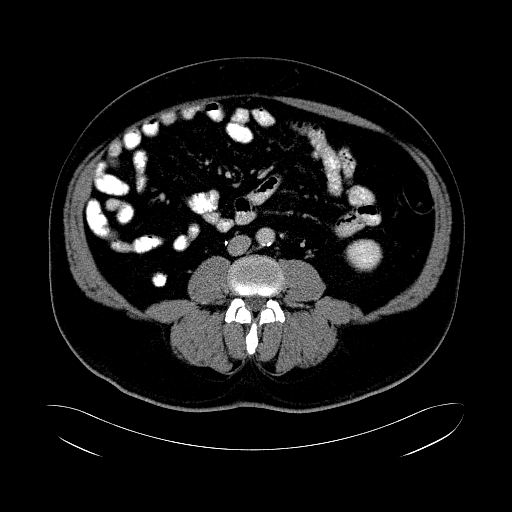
Picture 1: Venous-phase CT, axial slice, soft-tissue window.
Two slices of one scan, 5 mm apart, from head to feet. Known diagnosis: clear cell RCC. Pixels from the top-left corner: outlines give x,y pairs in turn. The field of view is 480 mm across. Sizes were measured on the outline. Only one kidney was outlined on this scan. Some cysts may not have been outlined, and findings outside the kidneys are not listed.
The picture shows the left kidney, 35 mm in long axis; outline (359,239,370,239,377,242,381,248,381,259,374,269,369,271,360,271,350,265,346,260,345,251,350,242).
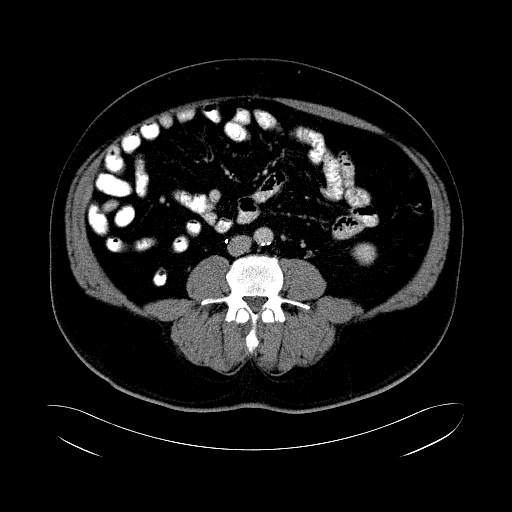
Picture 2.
The picture shows the left kidney, 24 mm in long axis; outline (364,242,373,244,375,247,376,256,373,262,367,265,359,264,351,252,354,246).